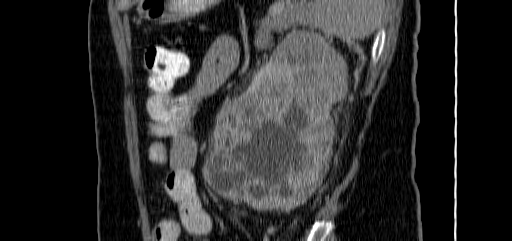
Sagittal reformat of a delayed-phase CT, soft-tissue window.
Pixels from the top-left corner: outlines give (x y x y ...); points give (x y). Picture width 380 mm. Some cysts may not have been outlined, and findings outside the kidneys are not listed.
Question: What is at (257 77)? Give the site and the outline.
Answer: Left kidney; outline (261 67 263 67 263 70 255 84 253 85 250 88 250 83 255 73 257 72).
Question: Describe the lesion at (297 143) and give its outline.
Answer: Mass in the left kidney, 143 × 92 mm; outline (295 28 312 28 321 32 344 56 347 65 348 92 345 99 335 103 329 112 335 133 328 169 321 183 305 203 287 212 256 210 244 202 235 204 211 189 203 176 202 169 210 147 215 117 224 101 243 92 249 85 250 88 255 84 263 70 263 64 287 32).
Tissue diagnosis of the mass in the left kidney: clear cell renal cell carcinoma.